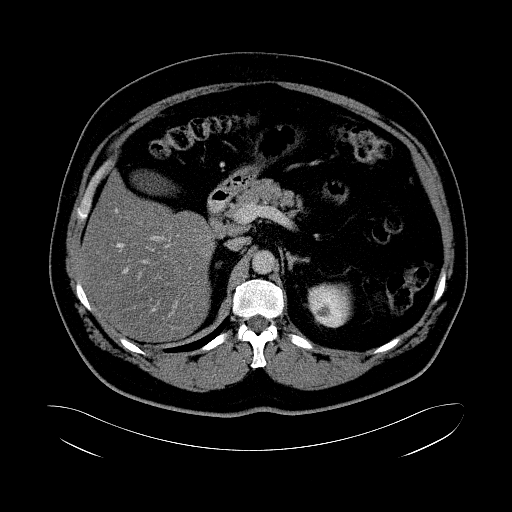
Picture 1: Axial slice of a venous-phase CT, soft-tissue window (W 300, L 70).
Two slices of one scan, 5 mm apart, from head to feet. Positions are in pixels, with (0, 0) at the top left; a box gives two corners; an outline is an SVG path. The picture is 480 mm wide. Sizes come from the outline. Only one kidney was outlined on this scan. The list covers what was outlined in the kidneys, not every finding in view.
The picture shows the region outlined as a mass in the upper pole of the left kidney, box x1=318 y1=307 x2=329 y2=315. Left kidney: 4.8 × 4.4 cm; outline M324 282L341 283L348 286L351 297V314L348 320L335 327L323 325L315 321L307 306L309 287Z.
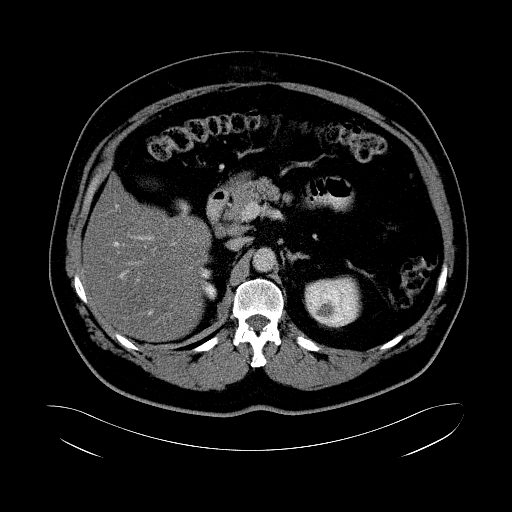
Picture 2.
The region outlined as a mass in the upper pole of the left kidney is seen; outline M324 304L330 306L331 310L329 315L325 316L318 313V309Z. Left kidney: 5.8 × 5.2 cm; outline M349 276L356 280L361 295L359 316L337 327L324 325L311 317L304 301L306 283L323 278Z.